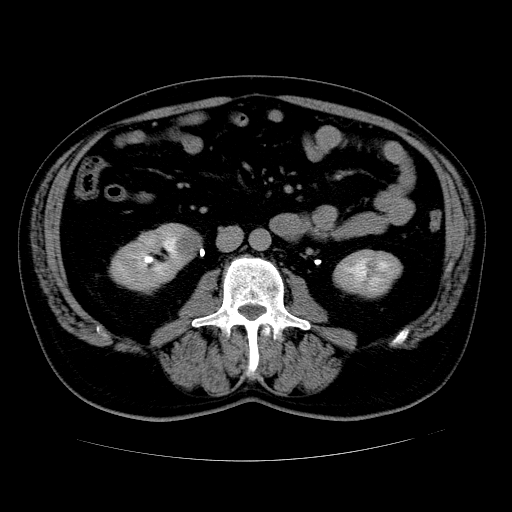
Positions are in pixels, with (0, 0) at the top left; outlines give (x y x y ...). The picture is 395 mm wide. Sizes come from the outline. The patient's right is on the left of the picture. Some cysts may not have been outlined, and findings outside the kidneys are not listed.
FINDINGS:
1. The right kidney is seen (73 × 44 mm); outline (166 223 177 223 190 227 176 235 172 248 178 257 191 260 171 281 152 294 142 294 118 285 110 277 108 269 112 256 142 231).
2. The region outlined for the tumor in the lower pole of the right kidney is seen; outline (187 228 191 228 201 236 202 243 195 257 189 260 176 255 173 249 173 244 176 235).
3. The left kidney is seen (56 × 39 mm); outline (369 249 392 254 401 262 402 269 401 276 386 295 371 299 344 293 333 285 332 272 336 263 351 253).
IMPRESSION: The tumor in the lower pole of the right kidney proved to be papillary RCC.
Contrast-enhanced CT (delayed phase), axial slice, soft-tissue window.